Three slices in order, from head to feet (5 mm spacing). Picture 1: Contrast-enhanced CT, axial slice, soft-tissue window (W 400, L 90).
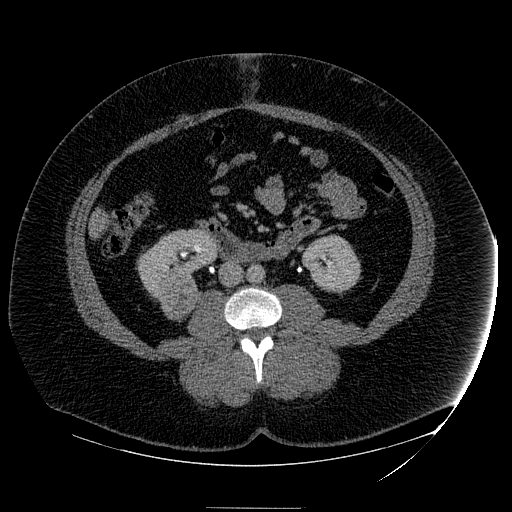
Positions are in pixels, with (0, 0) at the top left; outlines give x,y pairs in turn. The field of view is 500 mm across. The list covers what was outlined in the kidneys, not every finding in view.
| Finding | Details | Position |
|---|---|---|
| Right kidney | about 110 HU | outline (191,228,209,231,217,249,213,264,191,274,177,266,168,270,157,282,157,299,150,296,136,269,139,254,169,232) |
| Mass in the right kidney | 5.4 × 4.3 cm, averaging 85 HU | outline (177,267,187,270,193,277,200,294,194,308,185,319,179,322,168,319,164,315,157,295,158,282,161,277,168,270) |
| Left kidney | 6.1 cm in long axis, averaging 115 HU | outline (331,234,342,237,351,244,361,270,358,282,339,293,328,292,317,286,301,260,309,243) |
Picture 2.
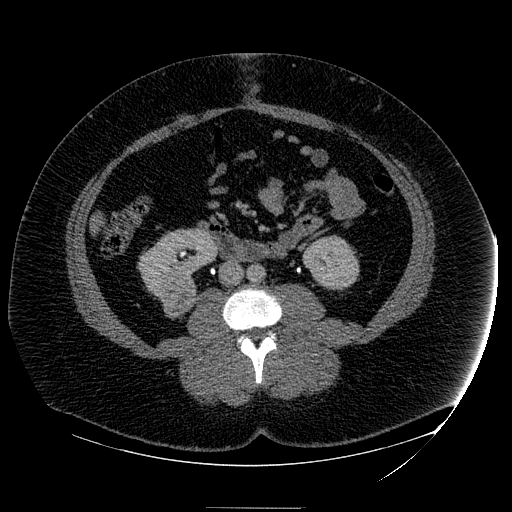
| Finding | Details | Position |
|---|---|---|
| Mass in the right kidney | 5.1 × 3.9 cm, averaging 90 HU | outline (175,268,190,274,196,286,196,294,191,309,182,316,172,319,165,316,157,291,160,278,169,270) |
| Right kidney | averaging 115 HU | outline (196,227,209,231,217,248,215,260,191,275,184,269,171,269,158,280,158,298,148,292,137,267,141,252,153,246,168,231) |
| Left kidney | 6.0 × 5.1 cm, about 115 HU | outline (336,235,352,247,358,260,359,274,350,286,341,290,327,289,317,284,304,265,302,258,304,250,320,237) |
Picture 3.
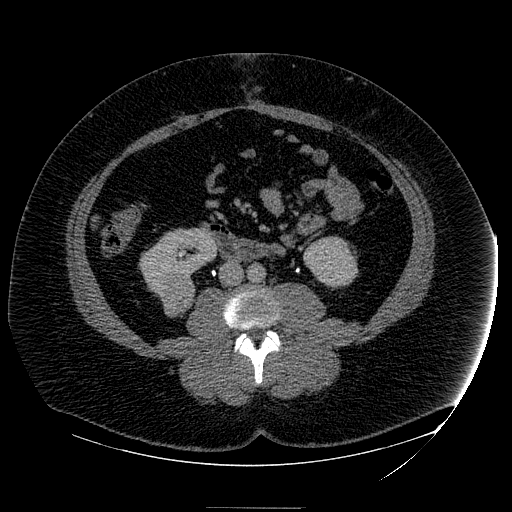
| Finding | Details | Position |
|---|---|---|
| Mass in the right kidney | 4.7 × 3.6 cm, about 95 HU | outline (171,270,175,270,189,274,195,290,190,308,177,316,171,317,165,314,158,291,161,276) |
| Right kidney | mean 110 HU | outline (179,227,199,227,210,231,216,245,216,255,213,261,190,276,175,269,163,274,159,279,158,296,147,289,138,268,141,252,156,243,164,232) |
| Left kidney | 5.8 cm in long axis, averaging 115 HU | outline (336,236,347,241,355,256,358,270,352,283,333,288,315,279,303,260,304,251,312,241,321,237) |
Tissue diagnosis of the mass in the right kidney: clear cell RCC.